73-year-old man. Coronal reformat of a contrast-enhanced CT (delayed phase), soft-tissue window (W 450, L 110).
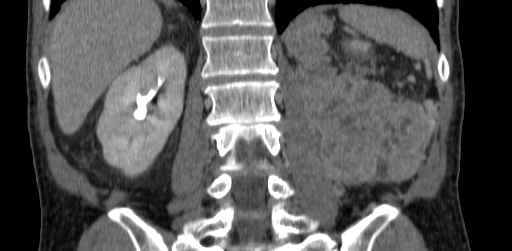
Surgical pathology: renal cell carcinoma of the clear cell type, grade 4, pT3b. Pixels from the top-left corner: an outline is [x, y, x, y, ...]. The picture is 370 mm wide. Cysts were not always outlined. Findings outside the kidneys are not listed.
The picture shows the right kidney, 10.1 cm in long axis, mean 175 HU; outline [171, 45, 182, 52, 186, 59, 182, 112, 162, 151, 151, 165, 138, 176, 126, 176, 105, 161, 97, 136, 97, 126, 104, 108, 105, 95, 113, 81, 126, 69, 142, 61, 157, 48]. The picture shows the left kidney, 1.5 × 0.7 cm, averaging 115 HU; outline [351, 40, 358, 40, 368, 43, 368, 47, 365, 51, 359, 51, 350, 47, 349, 43]. The picture shows a left renal mass, 10.8 × 8.2 cm, about 75 HU; outline [312, 73, 327, 73, 334, 76, 350, 73, 383, 83, 395, 94, 420, 102, 431, 120, 432, 133, 426, 158, 410, 179, 401, 182, 378, 181, 371, 184, 364, 183, 360, 186, 345, 186, 331, 181, 326, 176, 319, 145, 319, 135, 309, 124, 304, 113, 301, 93, 303, 75].